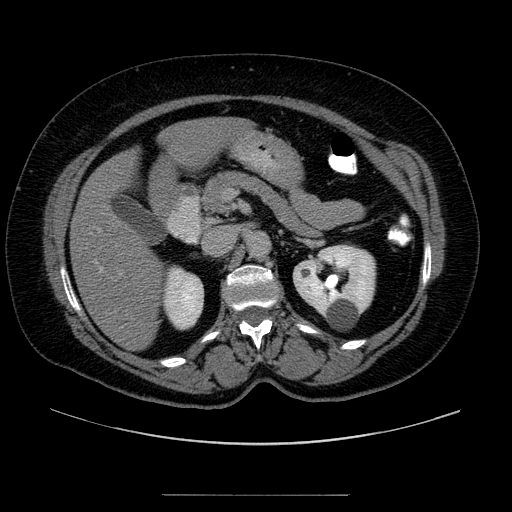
Picture 1: Axial slice of a contrast-enhanced CT (delayed phase), soft-tissue window.
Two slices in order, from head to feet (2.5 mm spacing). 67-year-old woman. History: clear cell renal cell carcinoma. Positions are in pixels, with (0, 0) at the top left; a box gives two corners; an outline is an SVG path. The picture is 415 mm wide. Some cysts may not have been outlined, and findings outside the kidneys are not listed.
The picture shows the right kidney, 55 mm in long axis; outline M173 264L196 275L204 289L201 314L192 328L182 330L173 327L163 308L168 266Z. Cyst in the upper pole of the left kidney (no. 1): 9 × 8 mm; box x1=301 y1=268 x2=310 y2=277. The left kidney is seen (70 mm in long axis); outline M341 243H350L365 249L375 259L377 274L373 299L360 315L353 302L338 297L329 304L325 318L305 303L296 291L292 279L294 267L315 256L321 249Z. A cyst in the upper pole of the left kidney (no. 2) is seen (28 × 27 mm); outline M338 298H345L353 302L357 307L359 315L352 328L341 331L331 328L325 317L329 304Z.
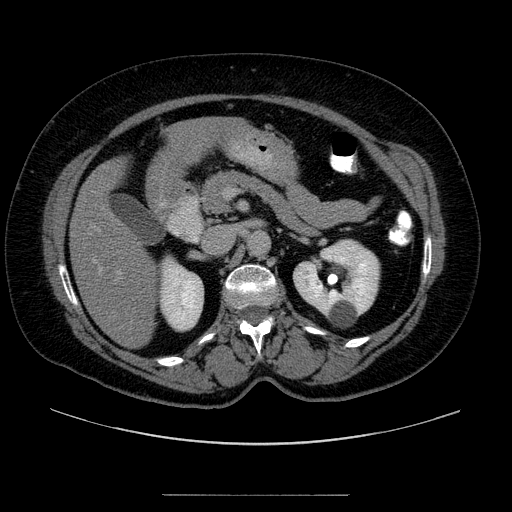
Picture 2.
The picture shows the right kidney, 65 × 38 mm; outline M165 254H171L180 264L196 273L204 286L202 312L196 325L185 331L170 328L159 307L161 260Z. Left kidney: 73 mm in long axis; outline M342 239H352L377 257L380 265L377 294L373 304L358 316L353 303L341 298L331 304L326 317L306 303L296 291L292 273L298 264L311 259L322 248Z. A cyst in the upper pole of the left kidney (no. 2) is seen (25 × 24 mm); outline M340 299L347 300L352 303L357 312V317L353 324L345 328L333 326L327 318L331 305Z.